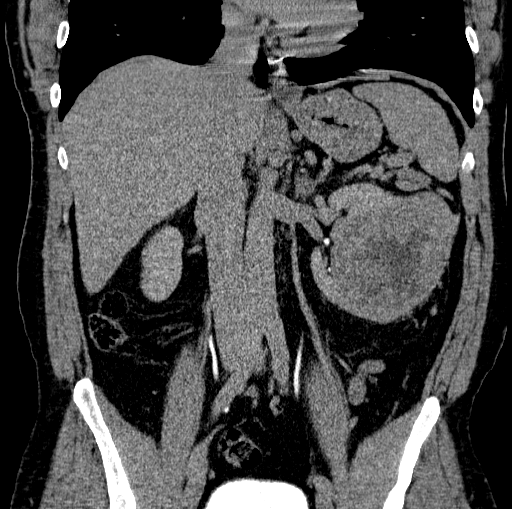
Delayed-phase CT, coronal reformat, soft-tissue window (W 300, L 70).
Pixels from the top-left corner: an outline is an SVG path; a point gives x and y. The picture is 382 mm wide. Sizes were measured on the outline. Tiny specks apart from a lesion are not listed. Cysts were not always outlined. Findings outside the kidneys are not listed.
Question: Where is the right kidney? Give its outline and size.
Answer: Outline M168 225L177 229L182 235L181 274L173 292L163 300L154 301L144 295L141 287L142 253L152 235Z, 58 × 31 mm, about 85 HU.
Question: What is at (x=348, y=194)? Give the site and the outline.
Answer: Left kidney, mean 75 HU; outline M355 183H375L385 193L375 201L354 205L347 212L343 210L344 217L338 219L332 227L331 224L326 226L320 224L325 237L330 238V244L325 247L324 253L328 259L331 274L332 302L322 295L317 287L310 264L313 249L320 244L312 236L316 214L335 190Z.
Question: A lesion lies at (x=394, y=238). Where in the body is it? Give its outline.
Answer: Mass in the left kidney, 115 mm in long axis, mean 50 HU; outline M431 192L443 198L452 213L458 214L457 228L439 282L427 299L416 305L408 314L390 322L380 323L353 315L332 302L330 234L333 224L338 219L345 217L354 205L375 201L386 193L396 197H407L414 193Z.
The mass in the left kidney proved to be clear cell RCC.